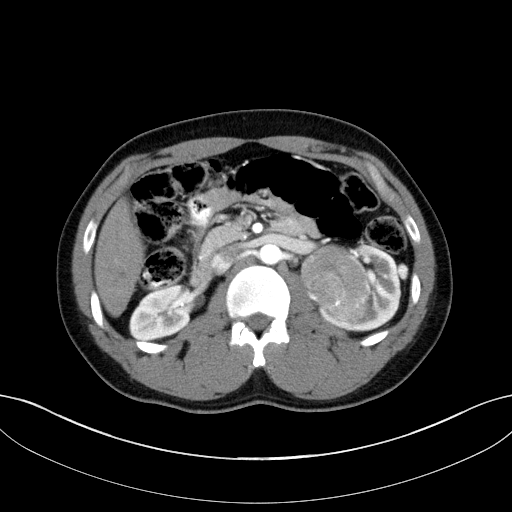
Picture 1: Axial slice of a contrast-enhanced CT (arterial phase), soft-tissue window (W 350, L 50).
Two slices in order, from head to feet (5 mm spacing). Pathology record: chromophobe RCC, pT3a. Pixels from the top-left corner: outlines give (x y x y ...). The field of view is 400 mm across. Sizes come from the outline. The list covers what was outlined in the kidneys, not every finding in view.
FINDINGS:
1. Right kidney: 59 × 37 mm, about 150 HU; outline (181 285 181 289 185 289 185 286 195 294 189 320 178 331 155 339 140 339 131 335 130 321 133 311 146 294 165 287).
2. Mass in the left kidney: 64 mm in long axis, mean 90 HU; outline (332 244 348 249 355 256 367 278 368 292 362 316 349 319 339 317 312 299 301 277 301 263 307 255).
3. The picture shows the left kidney, outline (365 244 392 255 396 263 400 296 395 314 387 323 369 330 348 330 326 321 319 306 339 318 356 319 363 315 369 292 368 278 363 266 349 250).
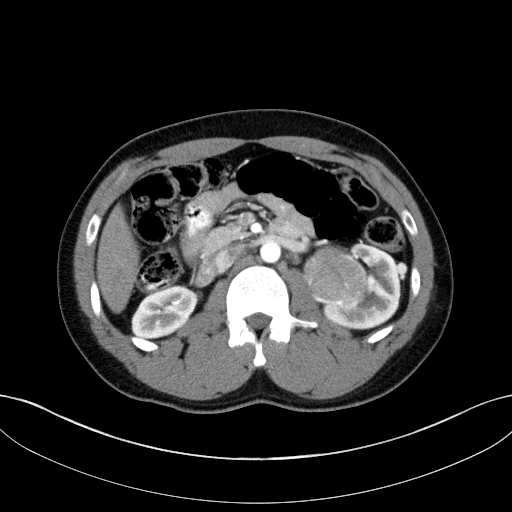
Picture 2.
FINDINGS:
1. Right kidney: 58 × 35 mm; outline (176 285 195 293 197 300 193 311 173 332 155 338 133 333 133 314 145 296).
2. Mass in the left kidney: 55 mm in long axis, about 90 HU; outline (326 246 345 249 363 268 366 287 356 308 345 311 314 298 304 277 303 267 306 258).
3. Left kidney: outline (358 243 391 254 396 262 400 296 394 315 384 323 365 329 349 328 329 320 320 301 347 312 356 308 363 299 367 287 366 273 348 250).